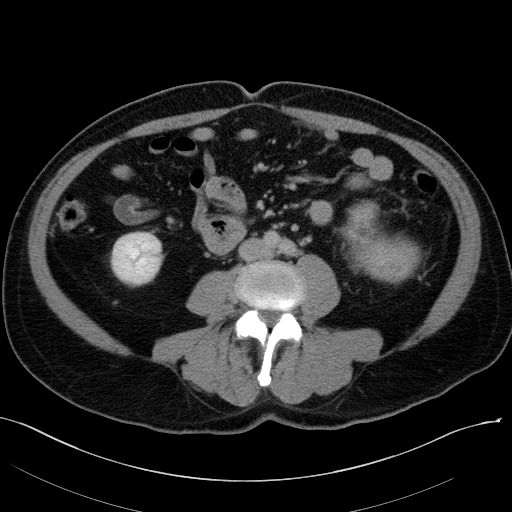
Picture 1: Delayed-phase CT, axial slice, soft-tissue window.
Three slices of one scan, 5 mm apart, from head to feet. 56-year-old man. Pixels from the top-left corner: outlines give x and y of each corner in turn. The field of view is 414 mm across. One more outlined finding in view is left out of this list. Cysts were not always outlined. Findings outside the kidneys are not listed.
Right kidney: 47 mm in long axis; <outline>150 232 161 243 163 258 159 271 146 284 129 286 118 280 111 270 109 256 113 244 119 237 127 233</outline>. A mass in the left kidney is seen (75 × 48 mm); <outline>365 200 374 202 378 208 376 221 379 231 388 237 401 235 415 242 420 250 421 257 413 275 398 283 392 283 371 277 362 269 355 272 352 271 348 255 350 246 340 231 347 223 348 210 352 205</outline>.
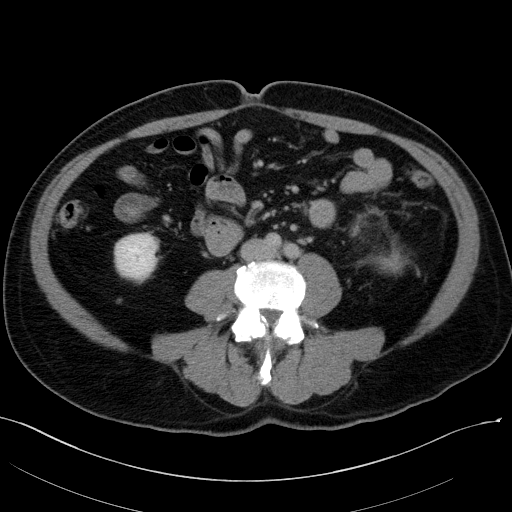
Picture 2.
Right kidney: 44 mm in long axis; <outline>147 232 159 239 159 248 156 254 159 260 151 277 141 283 136 283 116 273 113 261 113 248 121 237 132 233</outline>. The picture shows the outer part of the mass in the left kidney (part 1 of 2), 18 × 8 mm; <outline>361 215 365 224 360 227 358 234 353 235 352 225 357 216</outline>. The picture shows the outer part of the mass in the left kidney (part 2 of 2), 36 × 28 mm; <outline>395 240 396 246 401 248 402 250 402 253 407 255 408 261 404 265 402 272 399 274 379 272 374 264 364 262 365 258 369 255 377 255 379 252 390 251 393 245 393 241</outline>.
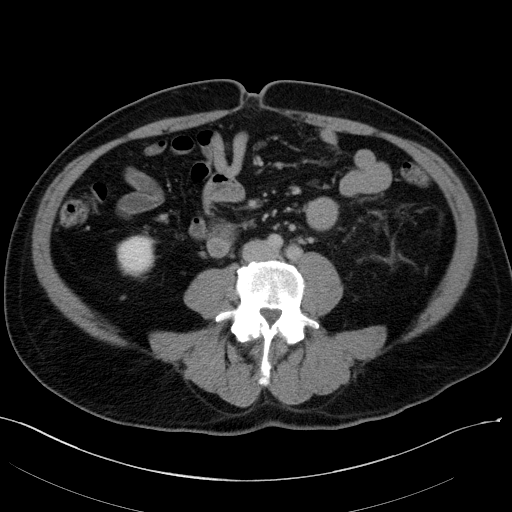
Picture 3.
The picture shows the right kidney, 38 mm in long axis; <outline>146 235 154 240 155 258 153 266 140 276 123 274 117 259 117 244 127 237</outline>.
The mass in the left kidney proved to be clear cell renal cell carcinoma.